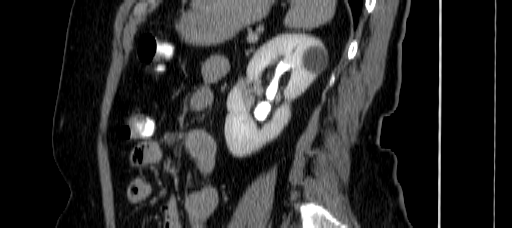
Sagittal reformat of a delayed-phase CT, soft-tissue window.
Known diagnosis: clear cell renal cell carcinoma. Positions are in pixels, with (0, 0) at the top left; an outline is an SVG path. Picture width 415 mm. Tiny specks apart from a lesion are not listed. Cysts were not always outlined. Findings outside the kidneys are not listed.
The left kidney is seen; outline M287 31L318 37L323 45L308 46L300 56L302 67L309 73L316 74L315 79L292 102L291 118L278 137L250 156H232L224 134L226 102L234 83L244 75L255 50L272 37Z. A cyst in the upper pole of the left kidney is seen (25 × 24 mm); outline M308 46H322L326 49L328 55V63L327 67L317 75L309 73L304 70L301 64V55Z.